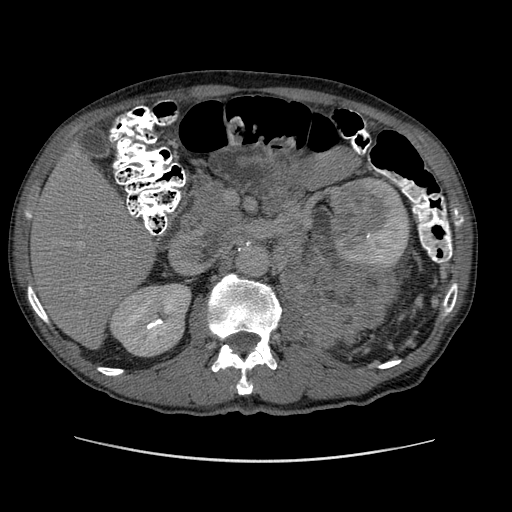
Contrast-enhanced CT (delayed phase), axial slice, soft-tissue window (W 450, L 110).
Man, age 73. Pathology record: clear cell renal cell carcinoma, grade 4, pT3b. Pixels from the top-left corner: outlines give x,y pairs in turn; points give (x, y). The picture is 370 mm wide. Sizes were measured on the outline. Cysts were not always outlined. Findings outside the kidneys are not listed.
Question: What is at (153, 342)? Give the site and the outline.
Answer: Right kidney, 66 mm in long axis, mean 150 HU; outline (169,283,188,286,191,298,184,331,177,344,167,351,155,356,137,356,129,353,112,336,109,325,115,307,141,287).
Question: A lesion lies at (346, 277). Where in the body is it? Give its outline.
Answer: Mass in the left kidney, 117 × 88 mm, about 75 HU; outline (351,187,380,198,386,209,385,220,381,228,361,238,353,238,345,231,335,232,338,248,349,258,394,267,400,289,384,323,375,329,360,331,351,345,337,340,327,346,314,339,305,328,298,308,284,295,280,275,287,260,301,256,312,228,301,228,305,216,310,213,315,219,326,220,331,213,330,191).
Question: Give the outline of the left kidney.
Answer: Outline (372,177,388,183,398,191,408,215,409,236,406,248,394,266,352,258,339,251,335,232,345,232,353,239,373,235,384,225,386,209,380,198,361,189,343,186,334,188,329,193,332,188,358,178), averaging 140 HU.